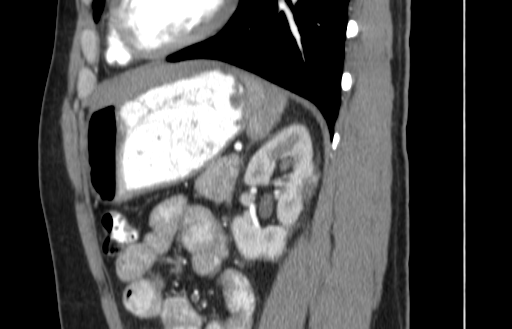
TECHNIQUE: Arterial-phase CT, sagittal reformat, soft-tissue window.
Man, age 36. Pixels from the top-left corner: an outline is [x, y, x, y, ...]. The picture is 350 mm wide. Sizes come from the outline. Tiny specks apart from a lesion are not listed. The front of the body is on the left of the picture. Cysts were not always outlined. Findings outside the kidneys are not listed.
FINDINGS: The left kidney is seen; outline [290, 124, 304, 124, 312, 142, 313, 173, 303, 181, 302, 211, 288, 234, 280, 255, 273, 259, 246, 259, 237, 248, 231, 224, 239, 215, 256, 218, 262, 227, 278, 224, 273, 181, 284, 173, 278, 164, 270, 183, 252, 189, 244, 180, 246, 168, 252, 155, 275, 133].